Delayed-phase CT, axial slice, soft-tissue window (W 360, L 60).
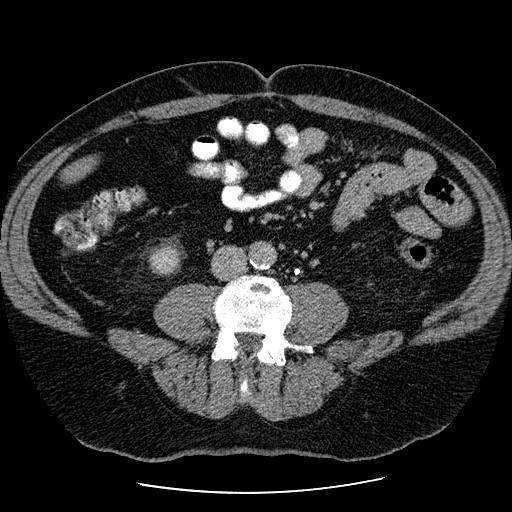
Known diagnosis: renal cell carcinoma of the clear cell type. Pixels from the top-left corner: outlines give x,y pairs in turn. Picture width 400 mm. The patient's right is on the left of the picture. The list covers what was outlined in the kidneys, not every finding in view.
FINDINGS: Right kidney: 2.8 × 2.6 cm, about 95 HU; outline (163,243,169,243,176,246,181,253,182,257,179,270,169,275,157,275,152,273,149,268,148,260,150,251,155,247).